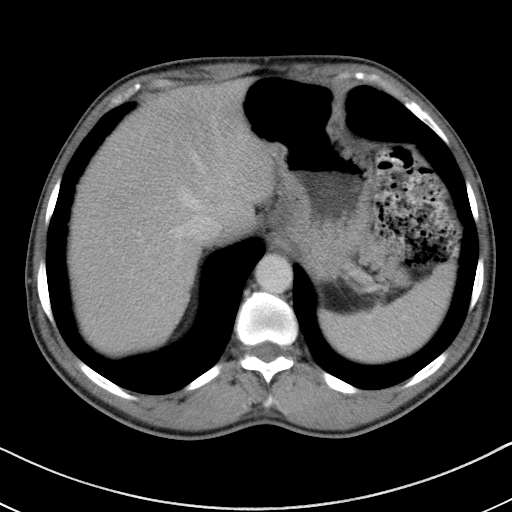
Picture 1: Contrast-enhanced CT (venous phase), axial slice, soft-tissue window (W 350, L 50).
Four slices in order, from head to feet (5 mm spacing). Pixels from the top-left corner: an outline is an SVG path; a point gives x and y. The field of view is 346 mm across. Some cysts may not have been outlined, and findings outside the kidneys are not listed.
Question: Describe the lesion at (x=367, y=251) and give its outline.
Answer: Outer part of the left renal mass, 38 mm in long axis; outline M374 239L385 250L394 252L395 261L407 275V282L402 285H396L385 280V273L381 269L382 260H372L362 253L368 241Z.
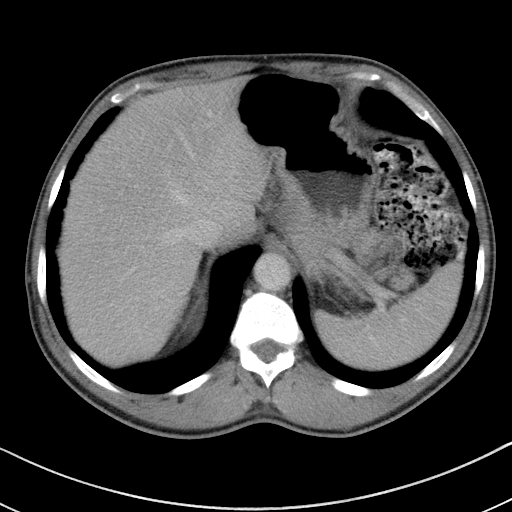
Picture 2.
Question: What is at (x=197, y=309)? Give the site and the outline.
Answer: Right kidney, mean −5 HU; outline M197 300H200L193 327L185 329L186 321Z.
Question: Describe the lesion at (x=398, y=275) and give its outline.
Answer: Edge of the left renal mass, 57 × 47 mm; outline M365 231H379L401 236L404 247L400 262L413 277L406 289L396 290L386 283L371 278L366 281L364 291L360 295L346 297L338 293L335 287L337 277L351 275L360 269L355 247Z.
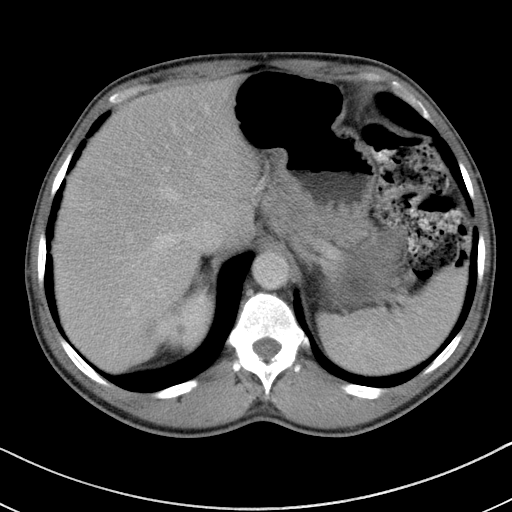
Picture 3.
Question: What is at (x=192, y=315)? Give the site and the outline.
Answer: Right kidney, 50 × 28 mm, averaging 95 HU; outline M209 287L213 293L214 304L211 321L203 339L189 352L173 351L163 345L158 331L159 324L177 311L186 296L197 288Z.
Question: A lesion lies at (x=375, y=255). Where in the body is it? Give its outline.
Answer: Outer part of the left renal mass, 74 × 53 mm; outline M370 224L378 227H391L405 233L406 265L414 276V281L406 293H393L386 301L358 307L352 311L332 309L322 305L321 299L323 267L326 261L336 259L340 250L357 230Z.
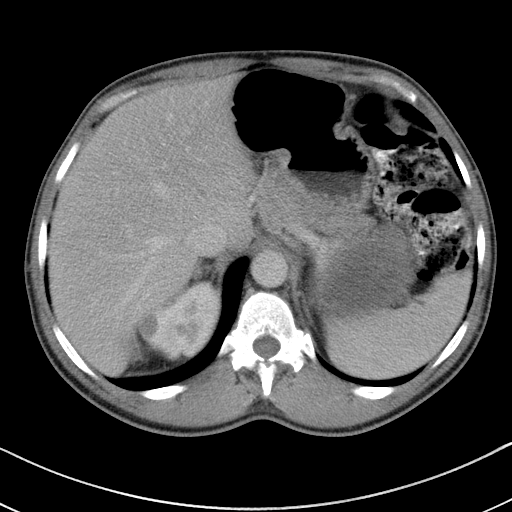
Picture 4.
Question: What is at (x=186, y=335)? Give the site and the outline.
Answer: Right kidney, 63 × 40 mm, about 110 HU; outline M207 281L219 286L221 305L218 321L210 340L200 351L188 359L173 361L152 351L144 341L142 335L153 334L158 326L152 313L172 302L190 285Z.
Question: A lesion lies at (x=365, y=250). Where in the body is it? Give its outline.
Answer: Edge of the left renal mass, 83 mm in long axis; outline M358 216H369L377 223H391L400 227L410 239L418 258L410 297L405 304L346 319H326L307 305L305 297L308 279L314 268L317 246L323 239L350 228Z.